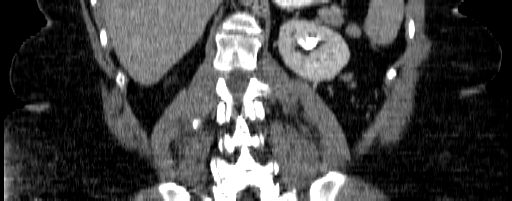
Delayed-phase CT, coronal reformat, soft-tissue window (W 400, L 90).
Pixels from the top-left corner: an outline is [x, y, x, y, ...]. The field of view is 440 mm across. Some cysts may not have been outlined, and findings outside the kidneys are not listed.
[{"finding": "left kidney", "details": "67 mm in long axis", "outline": "[294, 17, 316, 20, 335, 29, 346, 41, 350, 53, 349, 60, 332, 80, 312, 83, 285, 65, 276, 44, 279, 27, 284, 21]"}]